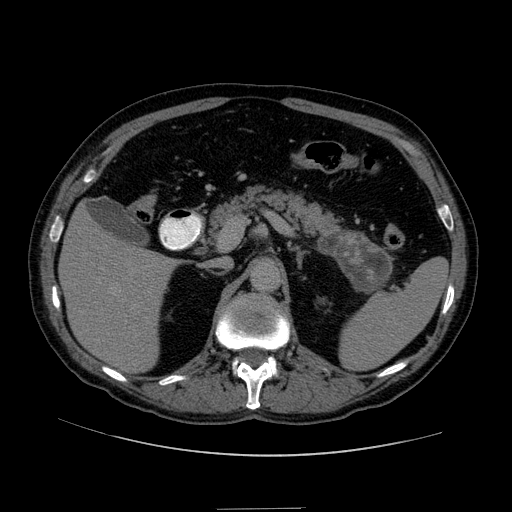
Picture 1: Contrast-enhanced CT, axial slice, soft-tissue window (W 450, L 110).
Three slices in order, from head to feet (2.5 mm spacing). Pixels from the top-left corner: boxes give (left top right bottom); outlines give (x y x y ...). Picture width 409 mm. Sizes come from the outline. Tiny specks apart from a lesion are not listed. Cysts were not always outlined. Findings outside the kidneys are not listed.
FINDINGS: The edge of the mass in the upper pole of the left kidney is seen (0.9 × 0.6 cm); box (316 297 327 304).
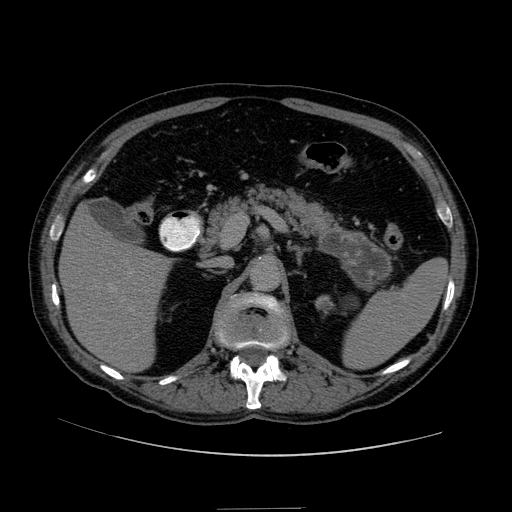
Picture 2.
FINDINGS:
1. Edge of the mass in the upper pole of the left kidney (part 1 of 2): 1.6 cm in long axis; outline (321 295 326 295 330 296 333 304 333 307 330 312 326 314 317 309 315 306 315 299).
2. The picture shows the edge of the mass in the upper pole of the left kidney (part 2 of 2), 1.7 cm in long axis; outline (348 296 356 297 359 304 358 307 353 309 347 308 345 314 344 314 342 303 343 300).
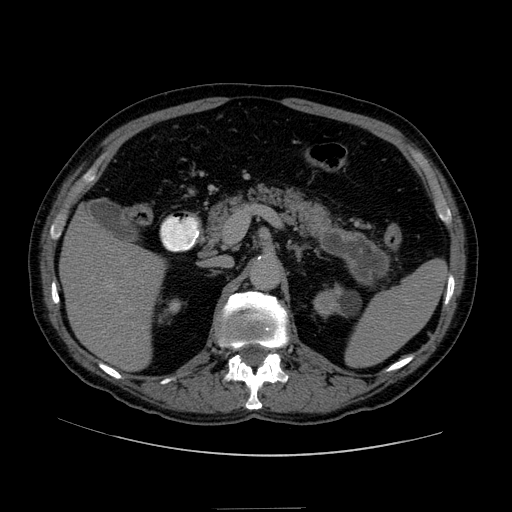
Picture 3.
FINDINGS:
1. The picture shows the right kidney, outline (176 298 184 301 178 313 170 316 169 323 165 320 159 323 158 316 166 306 166 300).
2. Left kidney: about 70 HU; outline (334 283 336 283 343 286 345 289 337 294 330 288 325 288 324 285 327 285 331 288).
3. Mass in the upper pole of the left kidney: 4.0 cm in long axis, mean 45 HU; outline (329 289 337 295 344 290 356 291 361 302 358 314 346 317 337 312 325 317 315 313 312 301 319 291).